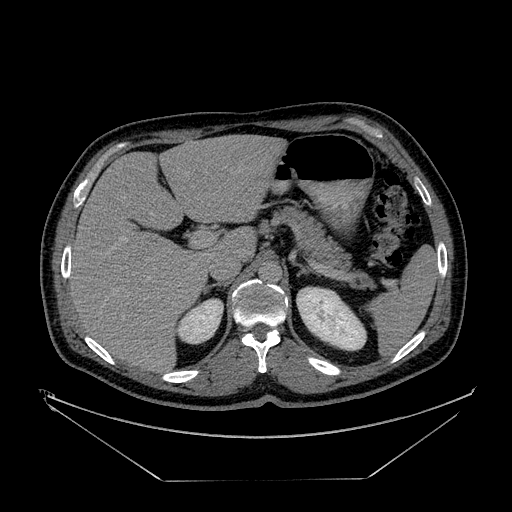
Picture 1: Axial slice of a contrast-enhanced CT, soft-tissue window.
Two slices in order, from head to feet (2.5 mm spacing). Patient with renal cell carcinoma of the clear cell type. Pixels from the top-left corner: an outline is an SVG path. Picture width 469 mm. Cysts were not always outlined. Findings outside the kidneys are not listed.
| Finding | Details | Position |
|---|---|---|
| Right kidney | 5.3 cm in long axis | outline M211 298H217L222 301L223 313L214 336L198 344H191L181 341L177 328L180 319L188 310L202 301Z |
| Left kidney | 7.8 cm in long axis | outline M324 287L336 292L363 324L366 339L363 347L358 350H343L313 336L305 327L296 306V295L301 288Z |
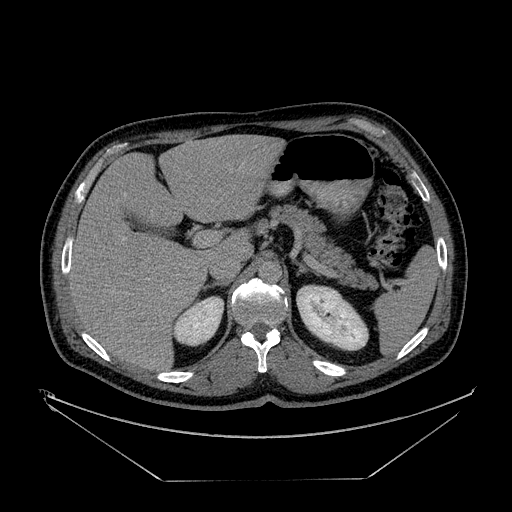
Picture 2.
| Finding | Details | Position |
|---|---|---|
| Right kidney | 5.8 × 3.5 cm | outline M208 296H220L223 300V312L214 336L204 343L195 346L184 345L176 341L174 337V323L179 314L195 302Z |
| Left kidney | 8.0 × 4.6 cm | outline M309 284L336 289L366 324L368 339L365 345L357 350H342L314 336L301 319L296 305V291Z |